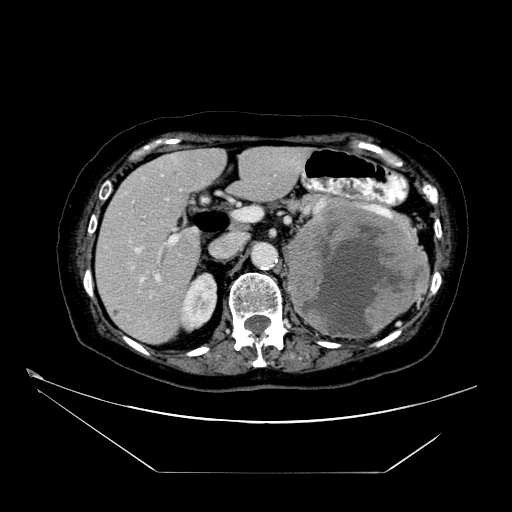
Contrast-enhanced CT, axial slice, soft-tissue window (W 300, L 70).
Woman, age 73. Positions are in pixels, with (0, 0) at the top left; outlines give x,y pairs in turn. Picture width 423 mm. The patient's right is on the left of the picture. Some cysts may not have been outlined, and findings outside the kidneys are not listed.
- Right kidney: 52 mm in long axis; outline (204,272,210,273,217,287,215,307,211,317,200,328,186,331,183,329,181,320,186,292,197,276)
- Region outlined for the mass in the left kidney: outline (333,198,369,207,379,219,382,244,391,262,405,273,422,269,417,294,408,309,368,338,332,338,304,323,294,310,287,289,289,270,284,253,288,244,314,211)
Tissue diagnosis of the mass in the left kidney: renal cell carcinoma of the clear cell type.